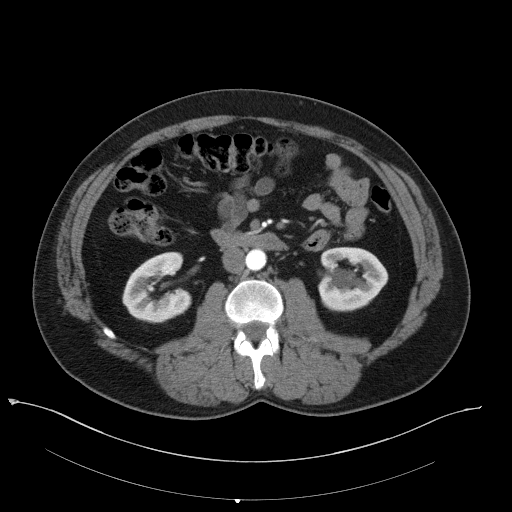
Picture 1: Axial slice of an arterial-phase CT, soft-tissue window (W 400, L 50).
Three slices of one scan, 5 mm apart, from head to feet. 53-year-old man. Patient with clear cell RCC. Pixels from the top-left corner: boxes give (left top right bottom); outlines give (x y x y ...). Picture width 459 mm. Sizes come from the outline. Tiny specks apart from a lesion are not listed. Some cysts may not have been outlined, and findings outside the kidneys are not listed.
The right kidney (part 1 of 2) is seen (71 mm in long axis); outline (176 252 181 254 181 268 176 274 165 276 157 282 151 294 157 299 167 291 180 287 191 296 191 305 182 314 162 322 136 319 122 300 126 282 131 272 146 259 157 254). Right kidney (part 2 of 2): box (160 281 172 289). Left kidney: 66 × 60 mm; outline (327 249 365 249 376 255 386 269 386 284 368 304 356 309 337 311 328 309 321 302 318 286 320 272 325 270 320 258).
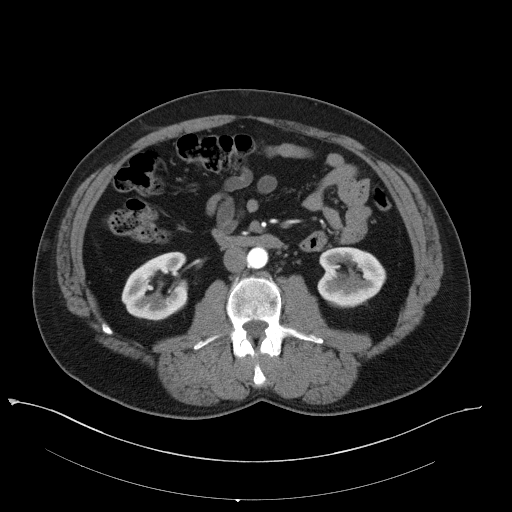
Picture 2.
The picture shows the right kidney, 73 × 54 mm; outline (175 251 185 254 186 261 178 271 181 279 186 280 187 297 181 309 166 318 156 320 128 313 121 295 129 274 146 260 160 254). Left kidney: 64 × 56 mm; outline (350 247 373 254 386 274 381 288 366 301 351 307 341 307 327 302 317 288 325 271 319 262 320 254 327 249).
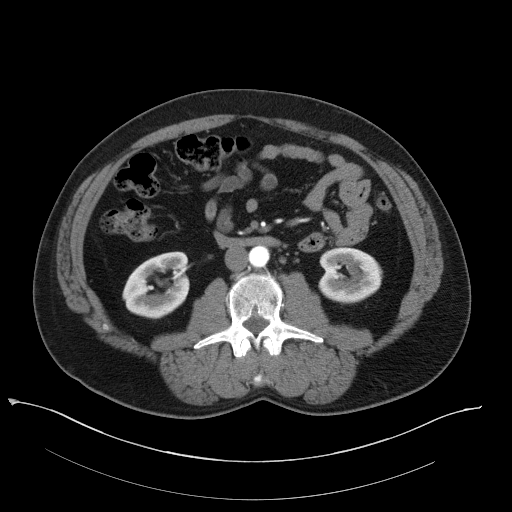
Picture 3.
The picture shows the right kidney, 73 × 51 mm; outline (179 251 186 254 188 267 185 273 189 280 189 288 181 304 157 318 135 314 126 309 122 293 126 280 136 266 158 254). Left kidney: 60 mm in long axis; outline (352 248 371 255 381 270 381 283 378 289 364 299 351 303 343 303 326 297 319 287 320 278 325 271 320 265 321 254 330 249).